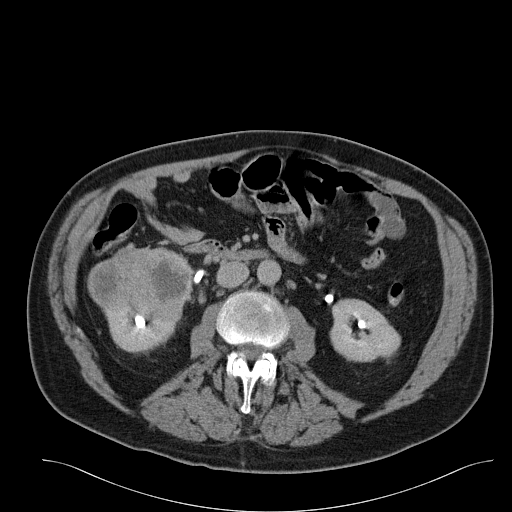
Picture 1: Delayed-phase CT, axial slice, soft-tissue window (W 400, L 50).
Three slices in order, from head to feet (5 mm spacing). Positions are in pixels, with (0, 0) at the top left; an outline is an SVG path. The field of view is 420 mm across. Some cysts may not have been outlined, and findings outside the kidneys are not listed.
| Finding | Details | Position |
|---|---|---|
| Tumor in the right kidney | 88 mm in long axis, averaging 65 HU | outline M127 246L138 249L165 248L182 255L192 269L190 298L183 307L180 318L174 322L161 321L130 311H104L92 299L88 290L87 280L91 269Z |
| Right kidney | 63 × 33 mm, averaging 130 HU | outline M103 311L130 312L161 322L178 321L174 334L164 344L147 352L134 353L115 345Z |
| Left kidney | 65 × 48 mm, averaging 110 HU | outline M347 298L362 300L387 318L400 336L396 353L388 358L378 357L364 362L347 360L338 354L329 335L333 325L332 305Z |
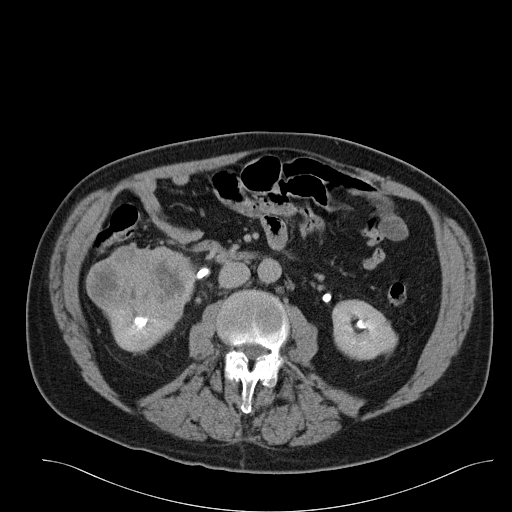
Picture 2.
| Finding | Details | Position |
|---|---|---|
| Right kidney | 58 × 31 mm, averaging 120 HU | outline M105 314L138 315L175 324L173 329L153 346L143 352H133L123 349L116 343Z |
| Tumor in the right kidney | 92 × 64 mm, about 65 HU | outline M133 244L139 249L152 250L164 246L182 253L195 266L194 288L182 315L175 322L131 313L107 314L91 301L87 293L86 277L91 266L121 246Z |
| Left kidney | 60 × 46 mm, averaging 105 HU | outline M357 299L379 310L398 336L392 352L360 360L342 353L336 346L333 336L332 312L336 304Z |
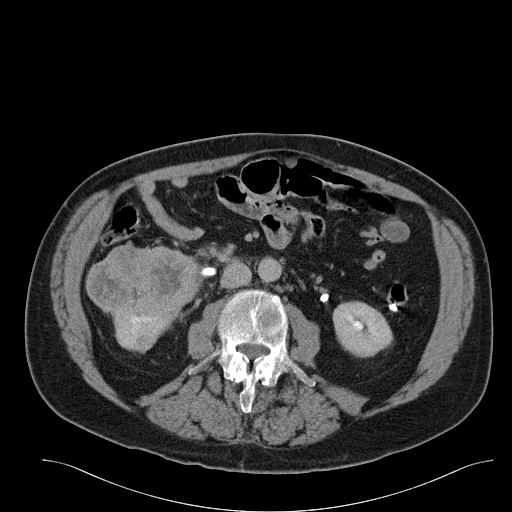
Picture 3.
| Finding | Details | Position |
|---|---|---|
| Right kidney | 51 × 30 mm, mean 105 HU | outline M110 314L135 315L171 324L145 352L133 351L117 342Z |
| Tumor in the right kidney | 97 mm in long axis, mean 65 HU | outline M127 243L142 249L163 246L193 257L199 266L202 279L197 294L182 307L180 315L172 322H164L134 314L103 312L91 300L85 285L92 264L105 258L112 248Z |
| Left kidney | 56 × 42 mm, averaging 105 HU | outline M358 301L376 309L389 325L393 337L391 346L370 357H356L344 350L336 338L332 317L336 305Z |
Pathology of the tumor in the right kidney: clear cell RCC.